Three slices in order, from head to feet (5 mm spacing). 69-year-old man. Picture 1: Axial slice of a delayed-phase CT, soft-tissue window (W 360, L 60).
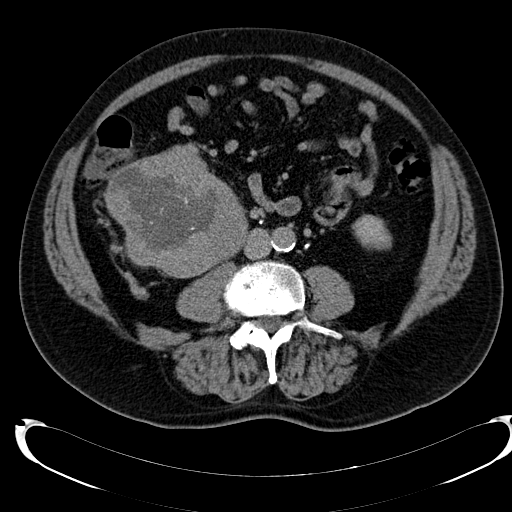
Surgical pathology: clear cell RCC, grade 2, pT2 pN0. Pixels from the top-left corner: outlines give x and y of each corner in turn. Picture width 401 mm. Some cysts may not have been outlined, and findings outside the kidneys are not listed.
FINDINGS:
1. A right renal mass is seen (11.8 × 10.3 cm, mean 45 HU); <outline>190 144 197 147 199 156 210 171 225 182 237 195 244 210 247 230 243 244 234 256 222 260 198 275 178 278 167 275 151 265 144 267 137 265 125 256 125 231 122 226 109 214 103 193 108 181 116 170 131 162 158 153 170 147</outline>.
2. The left kidney is seen (3.5 × 2.6 cm, averaging 65 HU); <outline>363 215 374 215 383 220 392 238 391 247 385 249 376 249 363 246 353 234 351 227 352 223</outline>.
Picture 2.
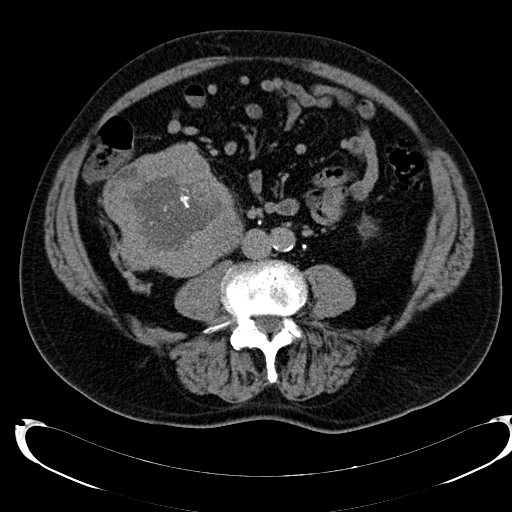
FINDINGS:
1. The picture shows a right renal mass, 11.6 × 10.8 cm, about 45 HU; <outline>178 143 193 143 218 180 232 193 243 224 242 235 237 247 215 260 211 266 195 275 175 277 152 267 143 270 131 269 121 256 122 231 108 216 102 203 104 185 117 170 143 155 159 152</outline>.
2. Left kidney: 1.8 cm in long axis, about 5 HU; <outline>363 216 368 216 377 227 373 236 365 238 359 232 358 225</outline>.
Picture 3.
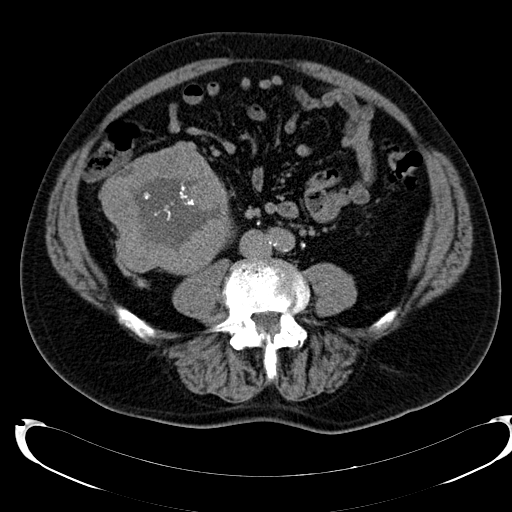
FINDINGS: A right renal mass is seen (11.2 × 10.8 cm, averaging 50 HU); <outline>178 142 190 142 224 186 235 236 210 263 190 274 176 274 159 267 144 272 133 271 117 256 118 231 103 212 99 196 106 178 145 154</outline>.